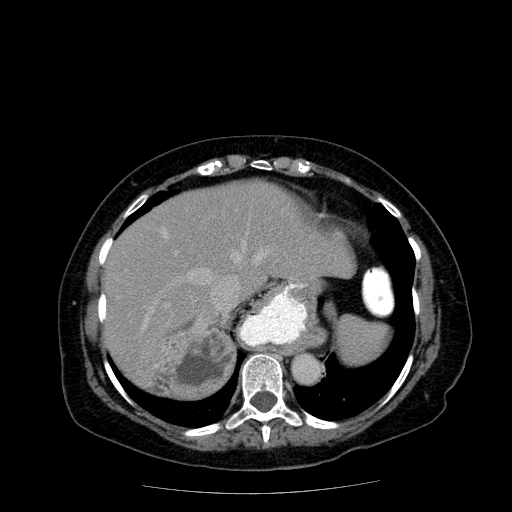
Picture 1: Delayed-phase CT, axial slice, soft-tissue window (W 400, L 90).
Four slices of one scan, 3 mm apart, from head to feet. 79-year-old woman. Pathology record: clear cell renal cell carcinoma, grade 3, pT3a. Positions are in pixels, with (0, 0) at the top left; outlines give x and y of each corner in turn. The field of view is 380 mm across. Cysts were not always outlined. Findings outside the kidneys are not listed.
[{"finding": "edge of the tumor in the right kidney", "details": "59 × 46 mm", "outline": "<outline>196 318 223 329 234 348 233 363 228 373 195 383 176 382 161 373 157 360 160 343 167 335 190 325</outline>"}]
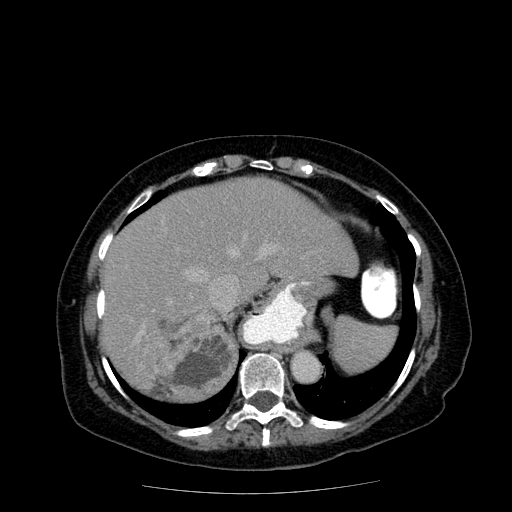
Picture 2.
[{"finding": "edge of the tumor in the right kidney", "details": "66 mm in long axis", "outline": "<outline>197 314 204 314 221 323 232 335 236 346 235 364 228 375 210 378 199 385 173 384 158 373 156 326 162 319 173 328</outline>"}]
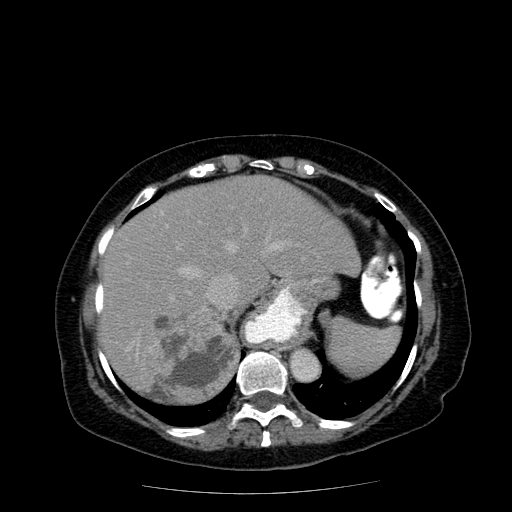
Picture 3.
[{"finding": "outer part of the tumor in the right kidney", "details": "69 × 65 mm", "outline": "<outline>206 307 214 310 237 343 238 357 231 374 199 387 169 384 158 374 152 330 154 322 162 326 164 317 176 320</outline>"}]
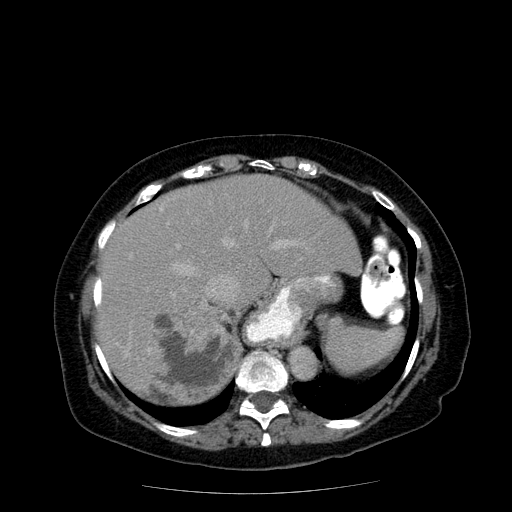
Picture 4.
[{"finding": "tumor in the right kidney", "details": "72 × 68 mm", "outline": "<outline>201 302 215 306 221 311 221 321 241 348 241 355 231 375 224 381 195 388 168 384 157 372 150 330 153 318 160 314 178 315</outline>"}]